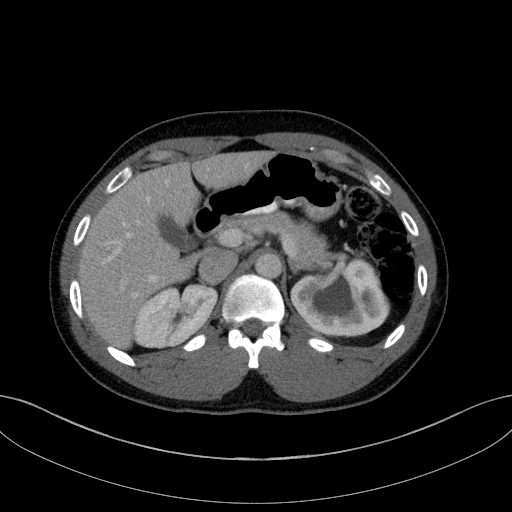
Picture 1: Contrast-enhanced CT (venous phase), axial slice, soft-tissue window, mean of 3 thin slices.
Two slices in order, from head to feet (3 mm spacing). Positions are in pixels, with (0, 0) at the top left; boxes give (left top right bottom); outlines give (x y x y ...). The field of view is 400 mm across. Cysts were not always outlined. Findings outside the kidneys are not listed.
- Right kidney: 75 × 42 mm; outline (194 284 204 285 216 291 217 299 209 316 194 334 180 344 170 347 145 347 136 343 134 328 138 312 147 300 171 288 181 293 187 286)
- Left kidney: 79 × 62 mm; outline (353 259 362 259 372 266 389 304 389 312 383 323 367 333 355 336 327 335 311 328 301 318 292 302 291 291 295 283 303 276 325 274 344 267)
- Edge of the left renal cyst: 5 mm in long axis; box (363 295 367 299)
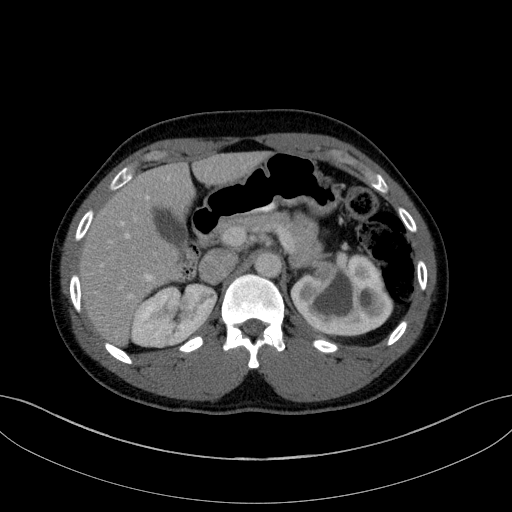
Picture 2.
- Right kidney: 76 mm in long axis; outline (195 283 215 291 217 298 204 323 180 343 164 347 145 347 133 342 132 331 136 310 157 292 174 287 182 294 188 285)
- Outer part of the tumor in the left kidney: 18 × 14 mm; outline (326 261 334 263 333 270 326 278 322 279 314 274 317 263)
- Left kidney: outline (356 254 365 256 379 269 385 288 392 300 393 307 388 319 372 330 351 336 327 334 307 323 291 297 293 284 305 275 313 274 322 279 326 279 335 266 348 260 351 255)
- Left renal cyst: 13 × 9 mm; outline (364 290 368 290 371 295 371 301 367 305 361 303 360 298 361 292)